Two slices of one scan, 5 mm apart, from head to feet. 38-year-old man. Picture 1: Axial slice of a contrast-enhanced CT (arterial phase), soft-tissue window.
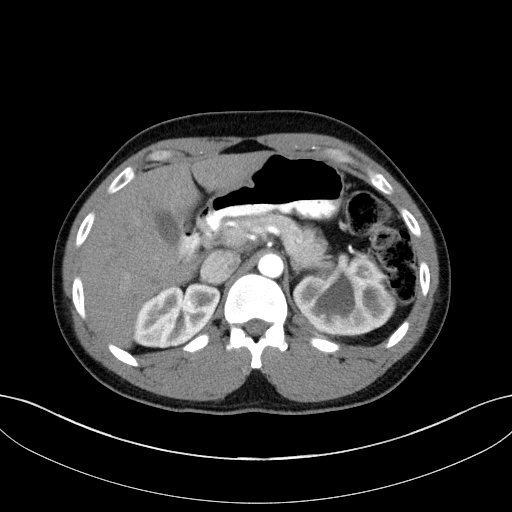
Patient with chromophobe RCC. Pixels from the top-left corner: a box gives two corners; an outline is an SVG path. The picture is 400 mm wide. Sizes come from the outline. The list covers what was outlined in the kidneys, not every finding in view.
- Right kidney: 77 × 44 mm; outline M193 283L211 286L219 291L220 297L209 321L198 333L181 345L148 347L134 341V327L139 310L146 300L171 287H179L184 291Z
- Edge of the mass in the left kidney (part 1 of 2): 13 × 6 mm; outline M334 268L326 276L320 275V272L324 269Z
- Edge of the mass in the left kidney (part 2 of 2): 6 × 3 mm; box x1=344 y1=280 x2=349 y2=286
- Left kidney: 82 mm in long axis; outline M358 252L368 254L385 274V286L396 300L392 315L380 326L358 335H334L317 329L301 314L295 302L293 292L296 284L304 276L319 273L320 276H328L338 265L347 262Z
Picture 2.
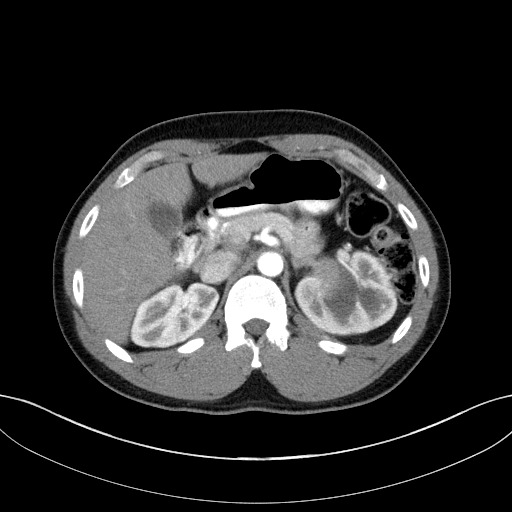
- Right kidney: 77 × 44 mm; outline M198 282L216 288L219 297L204 324L186 340L168 347H142L133 342L131 329L136 310L142 300L174 284L184 289Z
- Outer part of the mass in the left kidney: 39 × 29 mm; outline M322 256L332 257L337 259L348 269L353 278L352 294L349 296L348 293L344 290L338 292L329 299H325L319 291L318 282L312 272V267L317 258Z
- Left kidney: 81 × 68 mm; outline M359 250L371 252L391 276L397 303L393 317L369 331L337 335L317 327L302 312L295 297L298 281L311 271L324 299L344 291L350 296L354 278L338 259Z